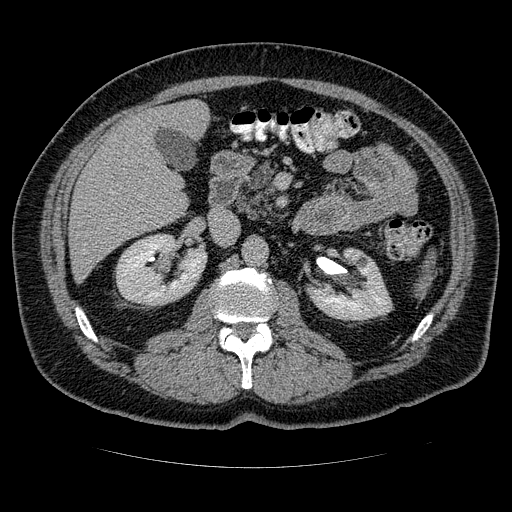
Contrast-enhanced CT (delayed phase), axial slice, soft-tissue window (W 350, L 50).
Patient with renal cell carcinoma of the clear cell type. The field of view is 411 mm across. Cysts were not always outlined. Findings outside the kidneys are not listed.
- Right kidney: 78 × 58 mm
- Left kidney: 72 mm in long axis
- Left renal cyst: 10 × 10 mm, averaging 20 HU